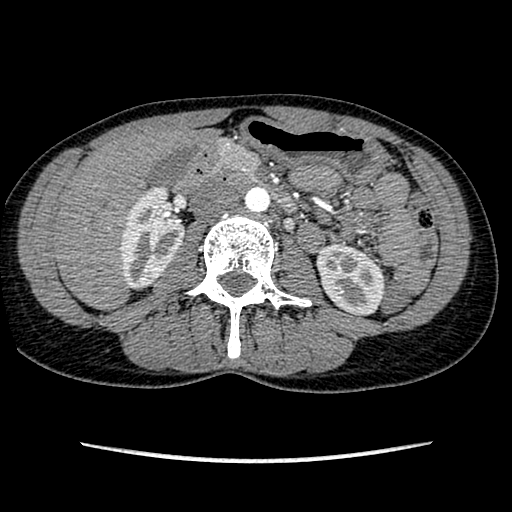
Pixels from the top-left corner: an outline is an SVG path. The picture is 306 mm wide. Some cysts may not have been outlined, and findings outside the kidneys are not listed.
The right kidney is seen (64 mm in long axis); outline M150 188H166L168 200L181 219L185 232L180 247L162 275L146 288L133 289L124 279L120 257L125 223L130 208Z. Left kidney: 50 × 35 mm; outline M330 245L353 247L364 252L380 268L384 281L383 295L373 313L366 315L349 313L339 308L329 298L322 288L316 264L317 255L321 248Z.
Axial slice of an arterial-phase CT, soft-tissue window.